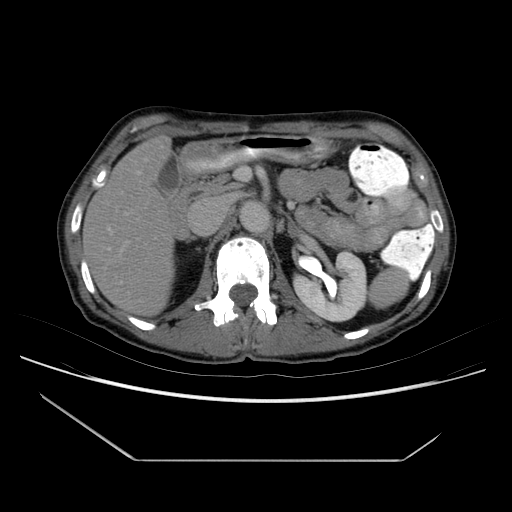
Picture 1: Contrast-enhanced CT, axial slice, soft-tissue window.
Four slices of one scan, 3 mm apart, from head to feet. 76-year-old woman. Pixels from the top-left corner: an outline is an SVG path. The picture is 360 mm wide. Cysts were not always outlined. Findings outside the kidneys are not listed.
FINDINGS: Left kidney: 54 × 50 mm; outline M348 252L363 263L366 277L365 301L351 318L341 321L327 320L316 314L300 299L293 286V276L295 273L308 275L319 264L324 269V263H334L338 253Z.
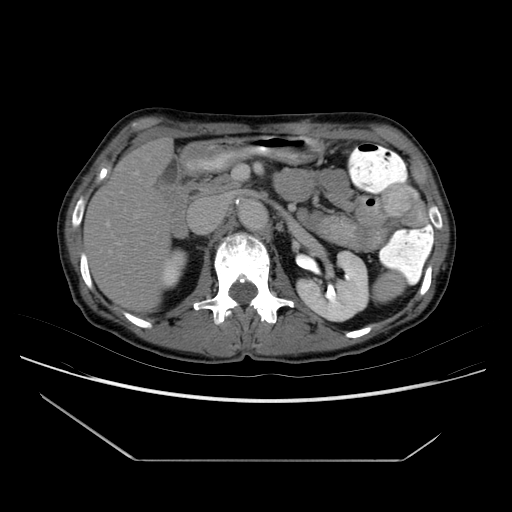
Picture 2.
FINDINGS:
1. The picture shows the right kidney, 30 × 16 mm; outline M177 247L186 252L187 261L177 285L172 288H168L162 281V272L166 259L174 248Z.
2. Left kidney: 52 mm in long axis; outline M346 251L364 263L368 298L365 308L351 318L332 321L316 313L304 303L296 290V282L300 278L314 275L317 268L323 271L324 262L328 261L332 263L336 276L341 277L343 272L336 266V257L339 252Z.
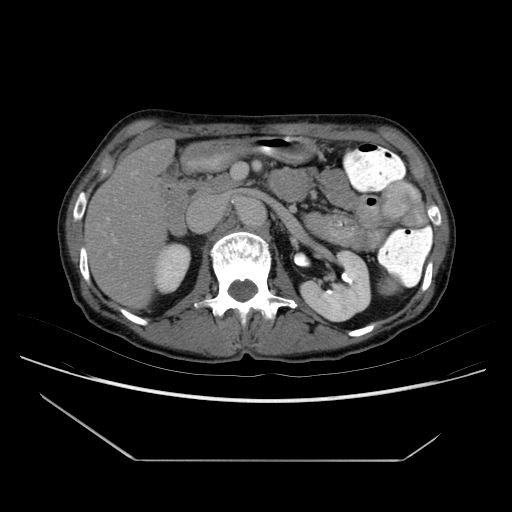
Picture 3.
FINDINGS:
1. The right kidney is seen (39 × 24 mm); outline M176 242L186 245L190 251V260L185 276L175 291L160 293L155 283V262L158 254L168 243Z.
2. The left kidney is seen (51 × 50 mm); outline M344 250L364 261L368 272L370 298L366 308L349 319L334 321L318 314L305 302L300 286L309 278L322 277L328 270L326 259Z.
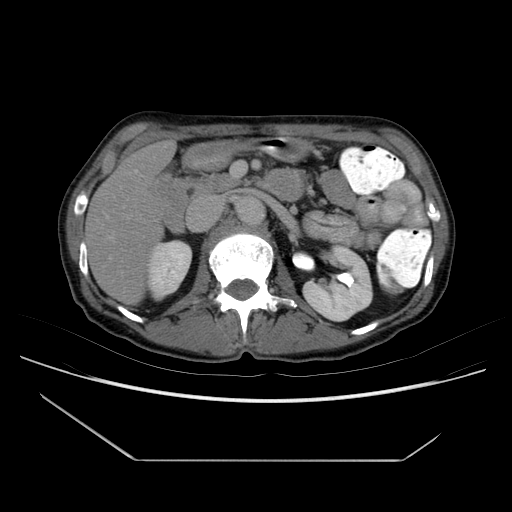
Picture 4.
FINDINGS:
1. The picture shows the right kidney, 47 × 30 mm; outline M174 239L186 242L191 248L192 255L185 277L173 293L160 301L152 299L147 281L148 261L152 248L161 242Z.
2. The left kidney is seen (54 mm in long axis); outline M334 245L346 247L362 258L369 273L372 293L368 306L340 321L320 314L307 303L302 290L311 277L328 279L330 274L340 272V269L324 260Z.